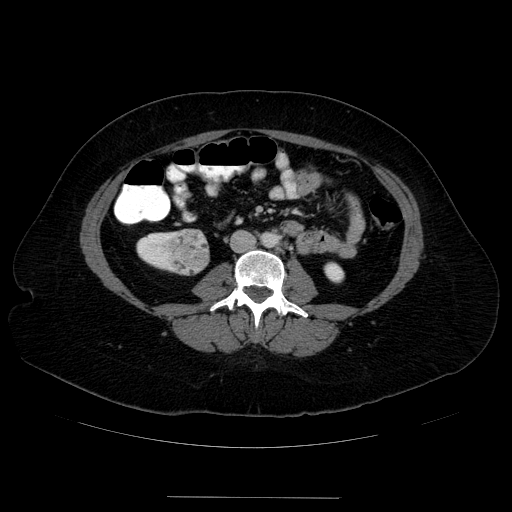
Axial slice of a contrast-enhanced CT, soft-tissue window (W 450, L 110).
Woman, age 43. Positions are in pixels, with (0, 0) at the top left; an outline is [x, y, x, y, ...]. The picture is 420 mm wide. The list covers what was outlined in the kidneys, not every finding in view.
- Right kidney: outline [181, 230, 172, 238, 168, 246, 168, 261, 174, 272, 155, 268, 138, 257, 136, 244, 141, 238, 149, 233]
- Region outlined for the tumor in the lower pole of the right kidney: outline [185, 229, 201, 230, 208, 244, 209, 259, 207, 266, 199, 272, 190, 275, 174, 272, 169, 260, 169, 243, 176, 234]
- Left kidney: 21 × 15 mm; outline [326, 262, 336, 262, 341, 267, 344, 273, 344, 279, 342, 282, 331, 282, 326, 278, 323, 268]
Tissue diagnosis of the tumor in the lower pole of the right kidney: clear cell RCC.